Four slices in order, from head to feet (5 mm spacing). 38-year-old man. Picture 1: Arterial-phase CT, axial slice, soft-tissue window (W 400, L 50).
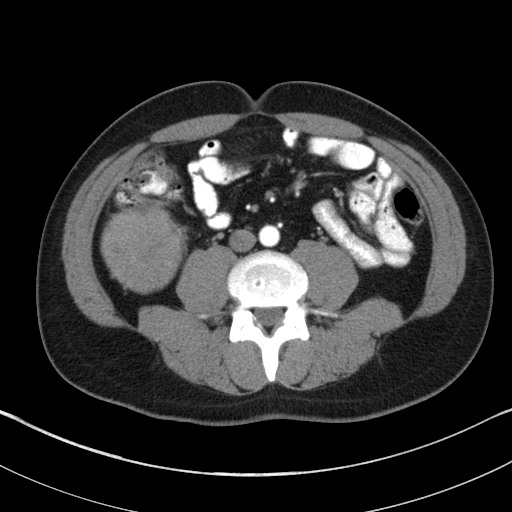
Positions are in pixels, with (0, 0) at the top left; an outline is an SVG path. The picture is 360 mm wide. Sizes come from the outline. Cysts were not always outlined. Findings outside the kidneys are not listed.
- Right renal mass: 64 mm in long axis; outline M157 204L185 231L186 252L170 282L161 288L143 293L124 287L112 276L101 252V237L113 214L131 208Z
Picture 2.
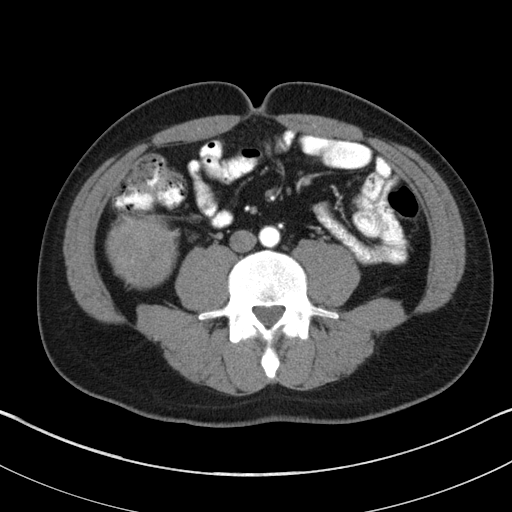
- Right renal mass: 56 mm in long axis; outline M147 214L162 215L168 226L176 231L177 235V254L170 275L159 284L136 288L126 283L114 272L106 249L109 231L119 216L129 215L140 218Z
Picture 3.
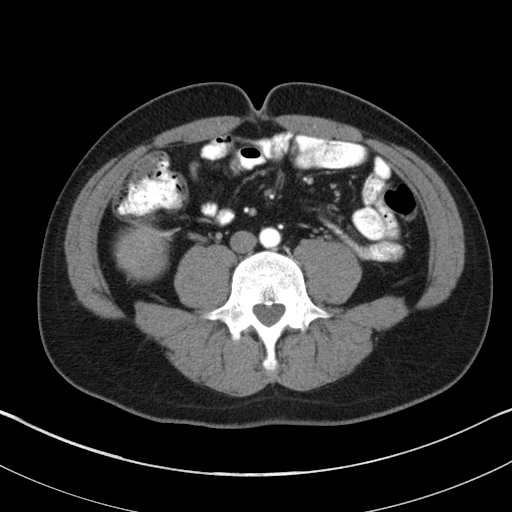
- Edge of the right renal mass: 42 × 40 mm; outline M142 224L154 226L161 230L169 246L167 265L164 271L147 281H137L128 278L125 272L117 266L114 246L120 230Z
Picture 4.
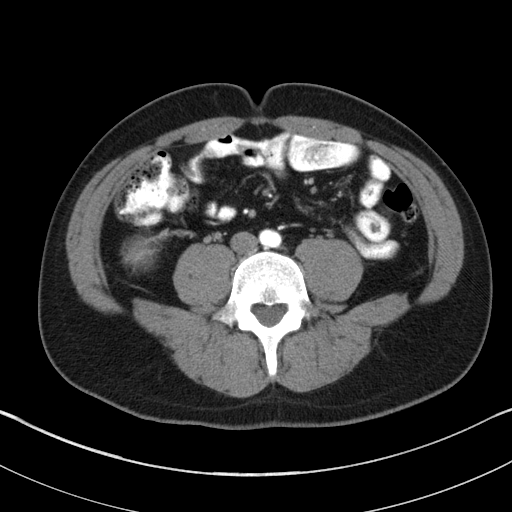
- Outer part of the right renal mass: 28 × 24 mm; outline M135 236H141L155 240L158 242V250L156 254L154 260L150 266L146 269L134 268L124 261L122 252L124 244Z
Tissue diagnosis of the right renal mass: chromophobe renal cell carcinoma.